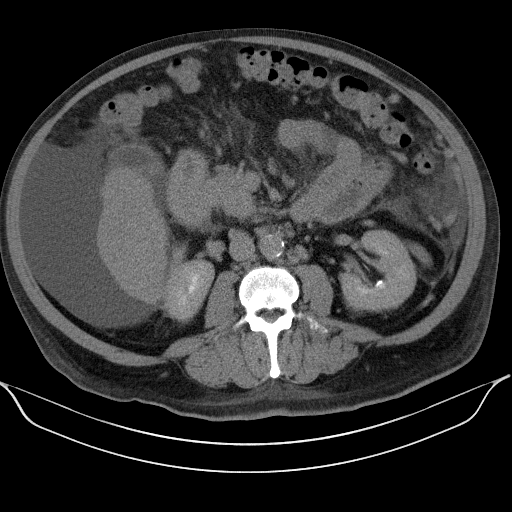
Contrast-enhanced CT (delayed phase), axial slice, soft-tissue window.
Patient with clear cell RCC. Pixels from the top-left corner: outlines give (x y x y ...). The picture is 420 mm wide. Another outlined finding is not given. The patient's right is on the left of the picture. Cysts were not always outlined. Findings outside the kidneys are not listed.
- Right kidney: 6.9 × 3.9 cm; outline (185 240 187 259 197 254 212 262 214 277 197 314 182 323 167 316 162 307 171 246 177 241)
- Left kidney: 7.2 × 6.3 cm; outline (368 230 388 230 403 240 416 270 414 288 396 308 380 312 355 311 347 306 338 278 339 272 343 270 341 264 349 254 364 269 362 260 352 249 353 243)